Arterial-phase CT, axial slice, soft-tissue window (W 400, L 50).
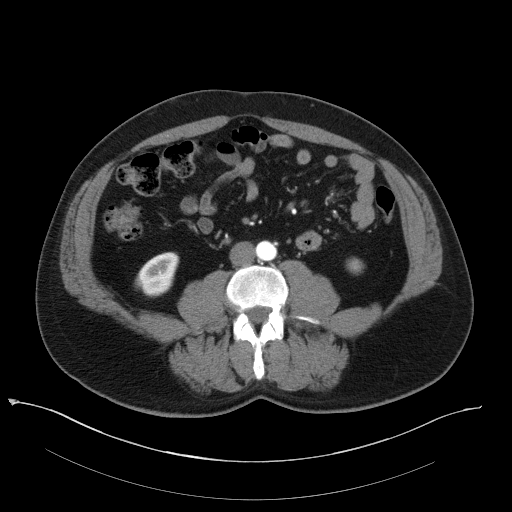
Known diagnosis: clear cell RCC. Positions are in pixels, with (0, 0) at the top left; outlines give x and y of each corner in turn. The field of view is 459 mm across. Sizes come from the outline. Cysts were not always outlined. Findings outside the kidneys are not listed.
FINDINGS:
1. Right kidney: 48 × 32 mm; <outline>165 252 177 254 179 261 172 284 166 292 156 296 150 296 136 288 136 275 149 259 157 254</outline>.
2. The picture shows the left kidney, 18 × 14 mm, about 40 HU; <outline>353 257 359 259 364 266 359 273 352 273 346 268 346 259</outline>.